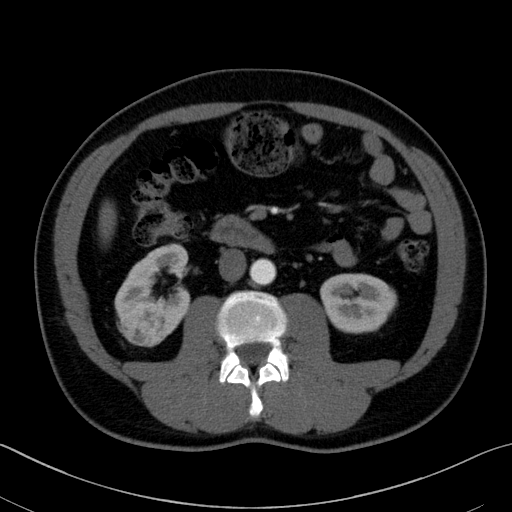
Picture 1: Axial slice of a contrast-enhanced CT, soft-tissue window.
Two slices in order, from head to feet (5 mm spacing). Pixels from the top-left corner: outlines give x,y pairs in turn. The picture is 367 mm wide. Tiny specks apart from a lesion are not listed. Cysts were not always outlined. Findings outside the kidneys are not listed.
| Finding | Details | Position |
|---|---|---|
| Mass in the right kidney | 38 mm in long axis | outline (136,300,146,300,160,304,165,317,165,335,160,343,152,346,137,345,131,343,120,334,117,328,117,317,126,303) |
| Right kidney | – | outline (174,243,182,245,187,253,188,271,181,282,190,299,187,311,176,329,165,337,166,316,160,304,135,299,126,303,117,315,114,299,123,279,140,258,158,247) |
| Left kidney | 57 × 44 mm | outline (342,273,368,274,383,280,397,295,397,303,378,330,346,333,336,329,327,317,320,296,323,281) |
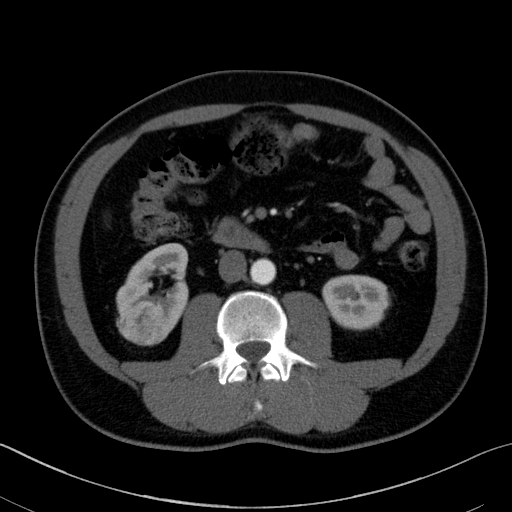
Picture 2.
| Finding | Details | Position |
|---|---|---|
| Mass in the right kidney | 38 mm in long axis | outline (143,300,159,303,167,320,166,337,151,345,139,345,123,338,118,331,116,319,121,309,127,304) |
| Right kidney | – | outline (177,243,183,245,187,253,185,280,188,296,174,328,168,333,168,320,159,303,149,299,127,304,118,314,116,293,131,266,146,252,163,244) |
| Left kidney | 50 × 41 mm | outline (347,274,365,275,380,280,387,288,390,300,384,317,373,328,344,328,331,316,323,300,322,288,326,280) |
The mass in the right kidney proved to be clear cell renal cell carcinoma.